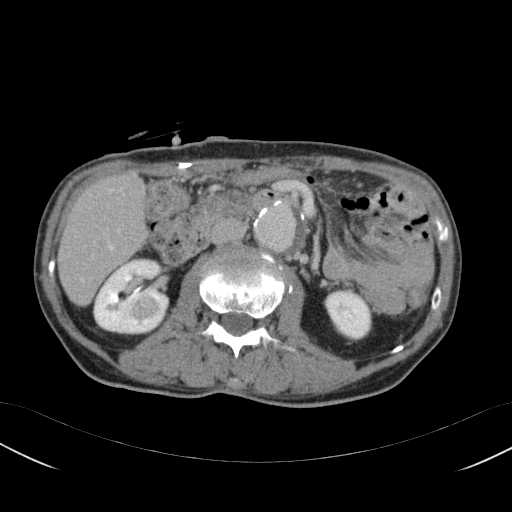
Axial slice of a contrast-enhanced CT, soft-tissue window (W 400, L 50).
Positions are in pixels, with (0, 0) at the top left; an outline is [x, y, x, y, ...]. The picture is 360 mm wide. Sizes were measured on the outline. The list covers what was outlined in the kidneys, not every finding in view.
Right kidney: 6.2 cm in long axis; outline [146, 258, 158, 261, 165, 284, 164, 293, 169, 301, 158, 326, 138, 334, 102, 329, 94, 318, 93, 309, 100, 288, 110, 275, 133, 259]. The picture shows the region outlined for the tumor in the middle part of the right kidney, outline [142, 293, 147, 293, 153, 296, 158, 304, 158, 309, 156, 314, 149, 318, 142, 320, 135, 319, 129, 314, 130, 302, 136, 296]. The picture shows the left kidney, 4.0 cm in long axis, averaging 160 HU; outline [336, 290, 349, 290, 361, 296, 368, 305, 371, 315, 371, 327, 367, 335, 359, 339, 352, 339, 336, 332, 324, 305, 327, 294].
Pathology of the tumor in the middle part of the right kidney: chromophobe renal cell carcinoma.